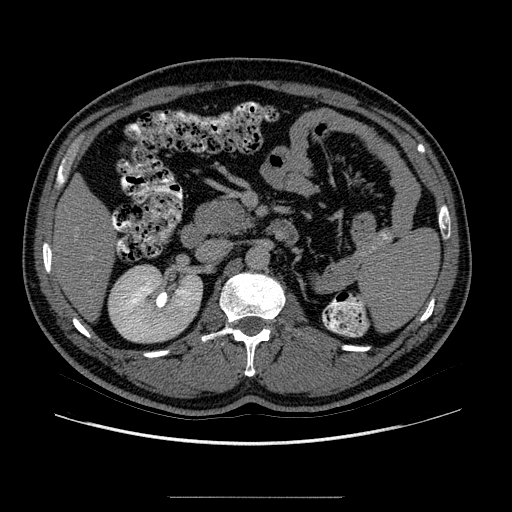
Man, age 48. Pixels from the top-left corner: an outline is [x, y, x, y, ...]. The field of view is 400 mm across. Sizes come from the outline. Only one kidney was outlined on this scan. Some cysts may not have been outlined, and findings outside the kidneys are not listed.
The right kidney is seen (78 mm in long axis); outline [138, 265, 154, 266, 162, 275, 173, 272, 177, 280, 179, 276, 190, 273, 202, 281, 202, 297, 195, 316, 180, 334, 170, 339, 154, 343, 133, 342, 119, 334, 111, 322, 111, 289, 120, 276].
Axial slice of a delayed-phase CT, soft-tissue window, mean of 5 thin slices.